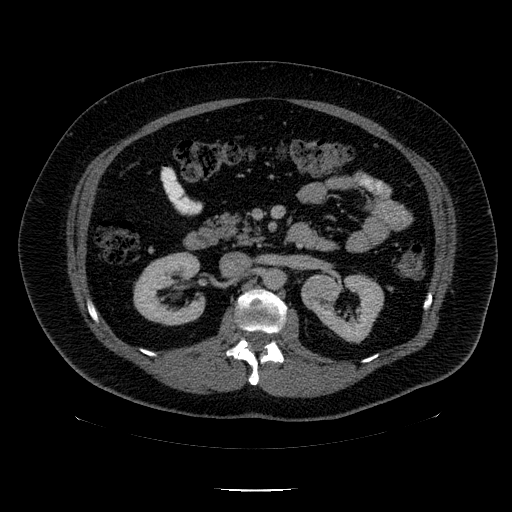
Axial slice of a contrast-enhanced CT, soft-tissue window (W 450, L 110).
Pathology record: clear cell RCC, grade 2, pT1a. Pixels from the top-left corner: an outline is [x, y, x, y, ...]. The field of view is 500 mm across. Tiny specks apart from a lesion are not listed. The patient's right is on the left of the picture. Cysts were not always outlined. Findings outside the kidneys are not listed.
- Right kidney: 7.9 cm in long axis, about 130 HU; outline [187, 252, 196, 256, 200, 264, 197, 273, 190, 280, 191, 282, 198, 281, 199, 284, 181, 288, 169, 286, 158, 290, 157, 295, 163, 303, 170, 306, 182, 307, 186, 300, 190, 302, 193, 299, 195, 293, 203, 293, 205, 304, 203, 313, 193, 321, 171, 326, 145, 318, 134, 305, 133, 291, 135, 282, 151, 261, 169, 254]
- Left renal mass: 3.9 × 3.6 cm, about 110 HU; outline [317, 274, 326, 275, 332, 278, 339, 285, 339, 294, 330, 309, 310, 309, 304, 305, 301, 296, 301, 288, 308, 277]
- Left kidney: averaging 130 HU; outline [363, 274, 375, 280, 382, 289, 382, 308, 369, 334, 358, 343, 348, 342, 323, 325, 312, 310, 329, 310, 333, 305, 340, 310, 339, 314, 342, 317, 348, 306, 355, 315, 360, 302, 358, 296, 345, 288, 340, 292, 339, 285, 329, 276, 339, 275, 342, 279, 349, 275]